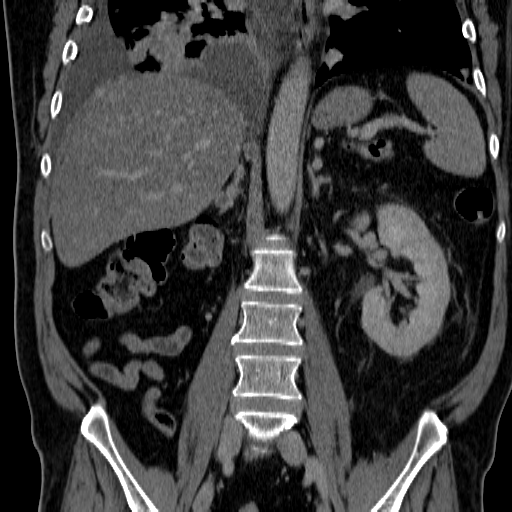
Coronal reformat of a contrast-enhanced CT (venous phase), soft-tissue window (W 450, L 110).
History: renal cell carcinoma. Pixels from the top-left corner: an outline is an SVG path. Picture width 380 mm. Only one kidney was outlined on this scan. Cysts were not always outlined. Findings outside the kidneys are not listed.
The left kidney is seen (11.6 × 6.6 cm, mean 105 HU); outline M393 203L407 205L423 221L444 253L450 283V297L439 333L411 357L388 355L369 338L361 322L366 286L371 280L381 282L383 270L377 265L372 251L354 241L352 224L357 216L366 213L369 222L366 230L373 232L377 238V210L381 205Z.